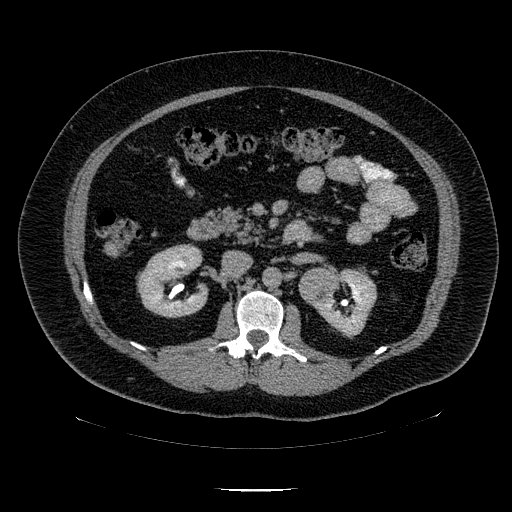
Picture 1: Axial slice of a contrast-enhanced CT, soft-tissue window (W 360, L 60).
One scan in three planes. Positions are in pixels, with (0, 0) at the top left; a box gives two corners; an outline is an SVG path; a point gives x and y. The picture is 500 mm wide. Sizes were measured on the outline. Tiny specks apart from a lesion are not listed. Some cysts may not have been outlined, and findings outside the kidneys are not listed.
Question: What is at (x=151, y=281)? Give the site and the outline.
Answer: Right kidney (part 1 of 2), 78 × 71 mm, averaging 120 HU; outline M178 244H191L200 249L202 260L200 266L183 277L184 288L175 298L182 300L187 292L196 291L199 282L206 284L208 289L206 303L196 312L184 316L167 317L151 312L141 302L137 288L138 274L154 254Z.
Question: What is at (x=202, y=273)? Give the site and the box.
Answer: Right kidney (part 2 of 2), 6 × 5 mm; box x1=200 y1=271 x2=204 y2=276.
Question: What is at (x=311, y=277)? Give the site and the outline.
Answer: Mass in the upper pole of the left kidney, 41 mm in long axis, about 75 HU; outline M315 267H324L336 275L338 286L329 302L312 305L306 302L300 295L298 285L300 278L307 270Z.
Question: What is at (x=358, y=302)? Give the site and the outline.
Answer: Left kidney; outline M331 267L338 272L347 268L361 270L375 284V302L365 325L352 337L344 336L330 326L313 306L329 302L333 297L338 303L350 295L349 286H345L347 294L341 285L337 289L339 280L329 269Z.
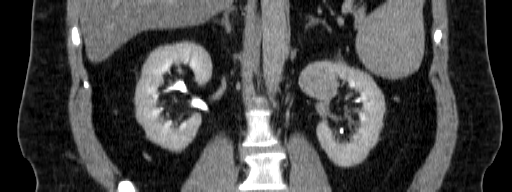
Picture 2: Contrast-enhanced CT, coronal reformat, soft-tissue window (W 360, L 60).
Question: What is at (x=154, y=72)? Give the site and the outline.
Answer: Right kidney (part 1 of 3), about 120 HU; outline M177 41H192L203 46L210 56L212 70L210 79L199 86L194 80L193 72L182 64L180 68L183 73H178L176 67H171L170 73L165 74L163 83L158 88L160 93L158 99L163 103V114L168 113L171 119L177 120L181 116V119L185 120L194 111L200 113L201 122L193 140L180 152L176 153L146 137L143 128L135 117V88L145 59L153 49Z.
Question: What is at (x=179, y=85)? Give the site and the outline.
Answer: Right kidney (part 2 of 3); outline M176 77L183 80L188 91V94H186L177 89L167 91L164 94L162 91L166 86L168 80L170 79L173 80Z.
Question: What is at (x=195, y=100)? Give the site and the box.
Answer: Right kidney (part 3 of 3), 13 × 10 mm; box x1=188 y1=95 x2=198 y2=107.
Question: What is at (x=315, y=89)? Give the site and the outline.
Answer: Mass in the upper pole of the left kidney, 42 × 37 mm, about 80 HU; outline M314 61L326 62L336 74L338 83L337 91L335 96L330 99H317L313 96H309L302 91L298 83L300 72L307 64Z.
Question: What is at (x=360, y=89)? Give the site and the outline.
Answer: Left kidney, about 105 HU; outline M324 59L343 61L367 72L384 98L385 111L379 139L362 163L346 168L330 160L318 140L316 129L324 111L320 100H330V112L341 118L336 121L327 117L331 127L343 128L340 137L345 141L351 131L344 116V106L351 110L361 104L352 101L357 94L344 99L352 90L346 84L339 86L335 72Z.
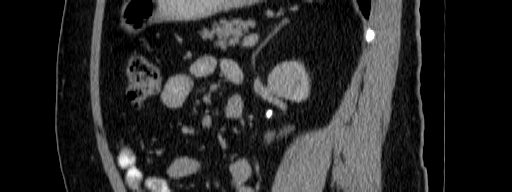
Picture 3: Contrast-enhanced CT, sagittal reformat, soft-tissue window (W 360, L 60).
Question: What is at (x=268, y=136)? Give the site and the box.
Answer: Left kidney (part 1 of 3), 8 × 6 mm; box x1=266 y1=133 x2=273 y2=140.
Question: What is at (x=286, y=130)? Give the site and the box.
Answer: Left kidney (part 2 of 3), 8 × 5 mm; box x1=284 y1=128 x2=291 y2=132.
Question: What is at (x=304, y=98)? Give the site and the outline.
Answer: Left kidney (part 3 of 3), averaging 80 HU; outline M298 61L303 64L308 74L309 93L305 99L300 101H292V99L302 91L306 80L305 72L296 62Z.
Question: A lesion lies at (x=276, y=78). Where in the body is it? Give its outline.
Answer: Mass in the upper pole of the left kidney, 40 mm in long axis, mean 80 HU; outline M283 61H292L296 62L305 74V80L302 91L291 99H285L282 97L272 94L267 85V77L274 67Z.
In three dimensions the mass in the upper pole of the left kidney is 41 × 37 mm across and 38 mm from top to bottom, with a volume near 29 mL.
Tissue diagnosis of the mass in the upper pole of the left kidney: clear cell renal cell carcinoma.